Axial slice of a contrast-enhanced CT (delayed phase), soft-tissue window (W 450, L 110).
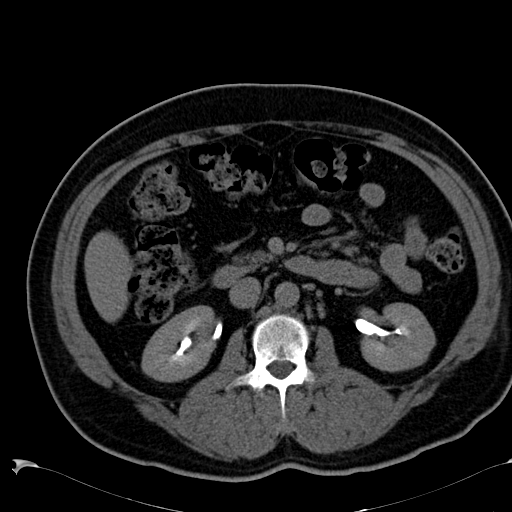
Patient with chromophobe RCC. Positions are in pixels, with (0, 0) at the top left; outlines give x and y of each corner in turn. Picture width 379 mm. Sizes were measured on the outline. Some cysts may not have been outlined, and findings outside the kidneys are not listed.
FINDINGS:
1. The right kidney is seen (69 mm in long axis, about 100 HU); <outline>199 305 211 307 216 318 216 343 206 366 187 378 172 382 160 381 146 375 141 366 143 353 155 330 185 309</outline>.
2. The left kidney is seen (58 × 53 mm, about 120 HU); <outline>398 302 405 303 418 309 427 319 435 335 434 347 427 360 417 366 393 372 381 370 371 366 363 357 360 345 362 335 359 329 373 313 382 314 385 306</outline>.